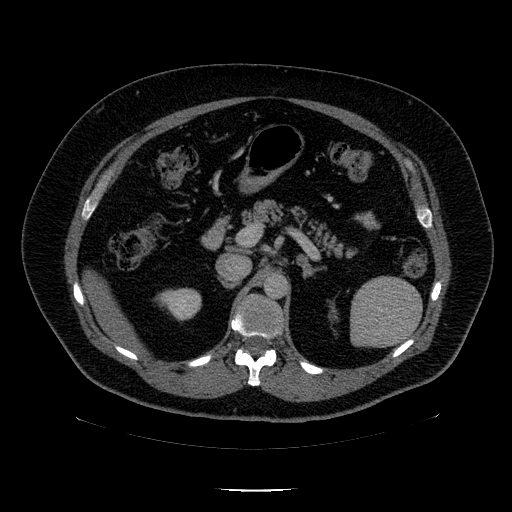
Picture 1: Axial slice of a contrast-enhanced CT, soft-tissue window (W 450, L 110).
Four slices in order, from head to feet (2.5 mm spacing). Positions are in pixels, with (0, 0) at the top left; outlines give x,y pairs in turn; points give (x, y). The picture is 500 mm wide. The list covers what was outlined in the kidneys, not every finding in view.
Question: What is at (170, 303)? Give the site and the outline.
Answer: Right kidney, 47 mm in long axis; outline (168,288,192,288,200,293,200,309,191,319,179,321,154,300,158,292).
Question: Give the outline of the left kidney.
Answer: Outline (330,307,334,307,336,309,338,318,337,320,330,320,329,319,328,315), 15 mm in long axis.
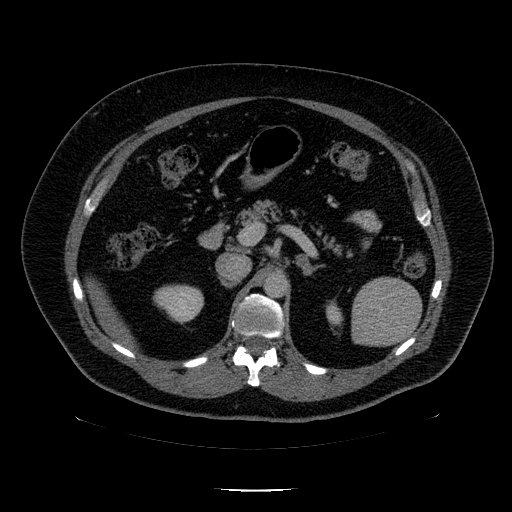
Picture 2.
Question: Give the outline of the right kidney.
Answer: Outline (166,284,185,284,196,287,203,295,203,306,193,319,182,323,174,321,154,303,152,298,154,290), 51 × 38 mm.
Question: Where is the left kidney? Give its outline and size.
Answer: Outline (332,302,336,303,337,306,340,309,343,318,340,326,333,326,328,321,326,315,326,307,328,303), 26 × 16 mm.
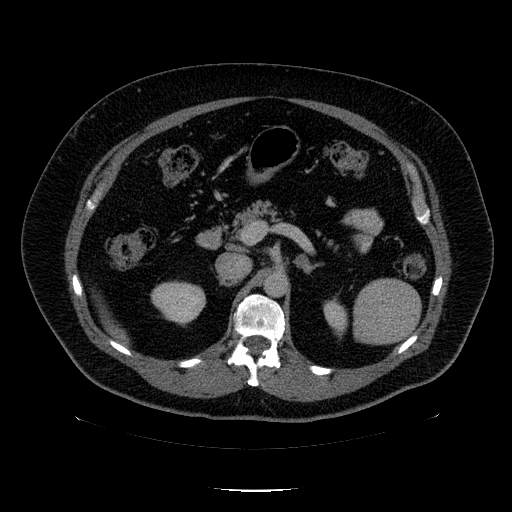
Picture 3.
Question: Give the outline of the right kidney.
Answer: Outline (173,280,197,285,203,290,205,305,196,318,183,325,165,319,151,302,150,293,156,285), 56 × 42 mm.
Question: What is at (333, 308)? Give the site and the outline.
Answer: Left kidney, 38 × 22 mm; outline (336,299,343,305,346,310,348,323,345,332,342,335,338,335,333,332,325,319,323,313,323,304,326,300).
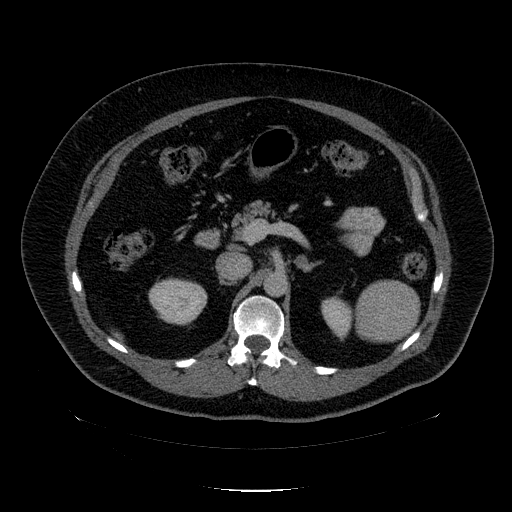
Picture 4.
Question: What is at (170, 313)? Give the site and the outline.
Answer: Right kidney, 59 × 46 mm; outline (172,277,199,284,206,292,206,304,196,319,186,325,165,322,158,318,148,298,148,291,155,282).
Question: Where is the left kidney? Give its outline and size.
Answer: Outline (327,297,339,297,352,307,352,325,344,339,335,336,323,319,320,306,321,300), 45 × 31 mm.